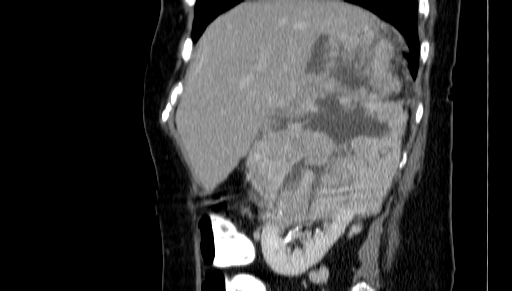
Sagittal reformat of a delayed-phase CT, soft-tissue window.
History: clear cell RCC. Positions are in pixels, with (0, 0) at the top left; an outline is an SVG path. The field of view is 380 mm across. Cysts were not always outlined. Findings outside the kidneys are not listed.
[{"finding": "right kidney", "outline": "M351 208L359 211L322 259L298 276L278 274L267 264L261 247L262 231L266 222L283 226L306 224L331 218L343 210Z"}, {"finding": "tumor in the right kidney", "details": "161 mm in long axis", "outline": "M364 28L368 31L365 37L373 38V49L378 56L389 59L390 69L398 77L400 86L390 98L401 103L406 113L399 169L386 195L372 213H360L351 208L331 217L306 223L283 225L266 221L247 181L245 165L253 143L261 134L270 99L304 75L312 46L317 40L323 41L325 32H349L355 35Z"}]